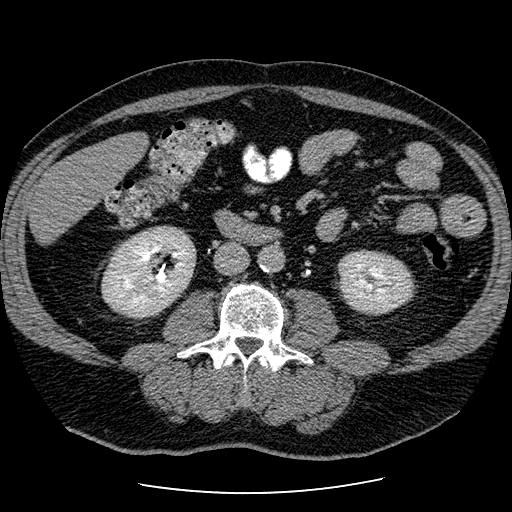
Delayed-phase CT, axial slice, soft-tissue window (W 360, L 60).
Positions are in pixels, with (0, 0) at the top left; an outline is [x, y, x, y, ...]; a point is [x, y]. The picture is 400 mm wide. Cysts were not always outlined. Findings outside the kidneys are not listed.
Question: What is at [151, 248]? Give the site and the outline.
Answer: Right kidney, 84 mm in long axis; outline [169, 226, 182, 229, 194, 245, 196, 262, 193, 275, 180, 297, 151, 317, 134, 319, 113, 312, 102, 298, 101, 284, 109, 257, 117, 245, 148, 228].
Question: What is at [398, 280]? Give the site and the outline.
Answer: Left kidney, 65 × 52 mm; outline [360, 250, 393, 255, 411, 273, 415, 287, 414, 296, 388, 313, 360, 313, 351, 309, 342, 298, 337, 265, 343, 255].